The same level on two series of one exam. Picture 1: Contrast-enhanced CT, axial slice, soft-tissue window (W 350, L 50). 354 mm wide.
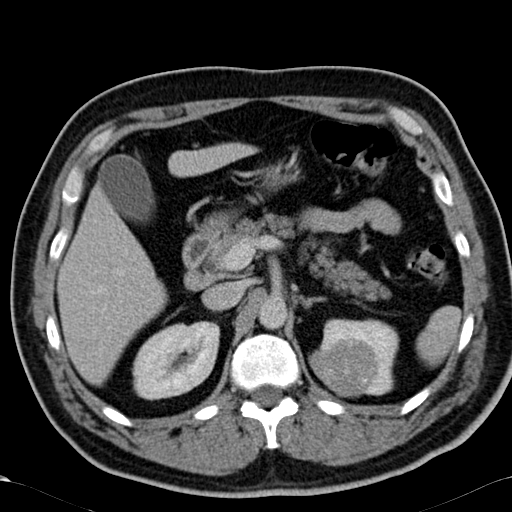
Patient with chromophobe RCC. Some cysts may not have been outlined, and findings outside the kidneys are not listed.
- Right kidney: 74 × 46 mm, mean 115 HU
- Mass in the upper pole of the left kidney: 51 × 42 mm, about 65 HU
- Left kidney: averaging 125 HU
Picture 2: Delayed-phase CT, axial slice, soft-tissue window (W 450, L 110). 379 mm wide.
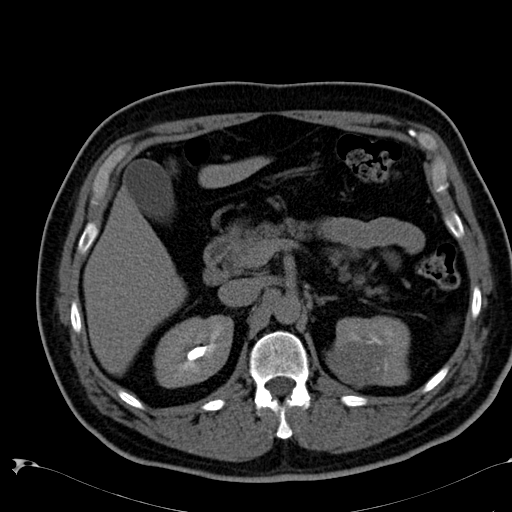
- Right kidney: 73 × 47 mm, about 110 HU
- Mass in the upper pole of the left kidney: 46 × 38 mm, about 45 HU
- Left kidney: mean 80 HU
The mass in the upper pole of the left kidney measures 65 HU on picture 1 and 45 HU on picture 2 (delayed phase).